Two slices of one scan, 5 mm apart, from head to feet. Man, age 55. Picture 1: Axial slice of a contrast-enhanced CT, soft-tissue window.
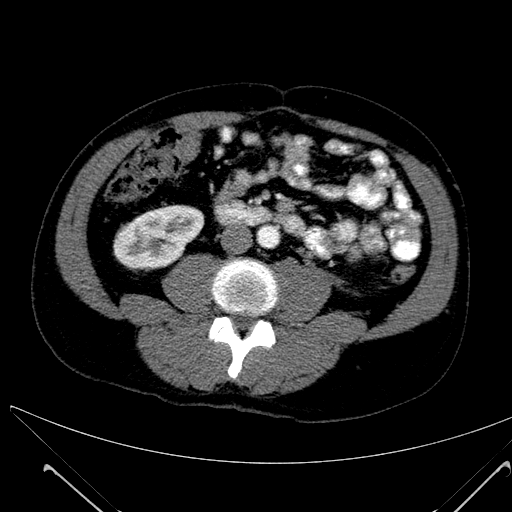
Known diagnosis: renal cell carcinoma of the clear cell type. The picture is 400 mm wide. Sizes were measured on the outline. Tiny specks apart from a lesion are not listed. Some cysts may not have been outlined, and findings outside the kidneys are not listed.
| Finding | Details |
|---|---|
| Right renal mass | 2.5 × 1.8 cm |
| Right kidney | 7.7 cm in long axis |
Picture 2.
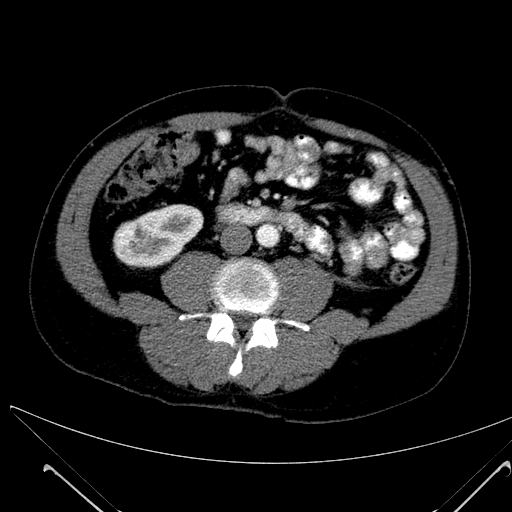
| Finding | Details |
|---|---|
| Right renal mass | 3.1 × 2.8 cm |
| Right kidney | – |